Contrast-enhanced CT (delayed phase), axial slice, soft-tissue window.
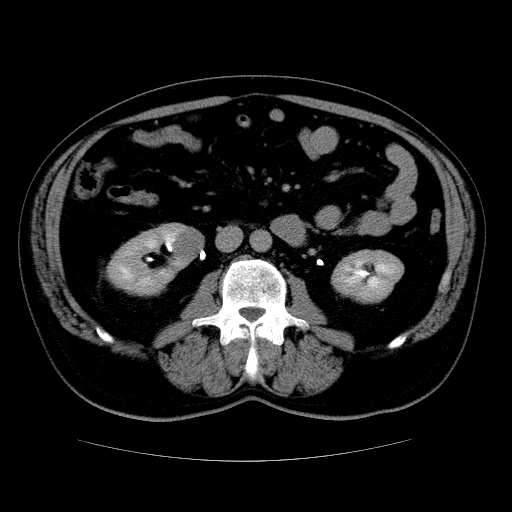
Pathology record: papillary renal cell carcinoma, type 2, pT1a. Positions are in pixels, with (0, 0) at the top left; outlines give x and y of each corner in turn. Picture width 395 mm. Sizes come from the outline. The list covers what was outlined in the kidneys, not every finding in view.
FINDINGS:
1. Right kidney: <outline>173 222 188 226 175 233 170 245 175 258 190 262 157 296 130 295 114 288 106 278 105 269 112 255 140 231</outline>.
2. The region outlined for the mass in the lower pole of the right kidney is seen; <outline>187 227 193 227 200 231 204 239 203 247 192 261 185 261 175 258 171 245 175 233</outline>.
3. The left kidney is seen (58 mm in long axis); <outline>363 249 379 249 398 257 403 265 403 272 388 296 378 302 362 303 341 296 332 287 332 271 343 257</outline>.